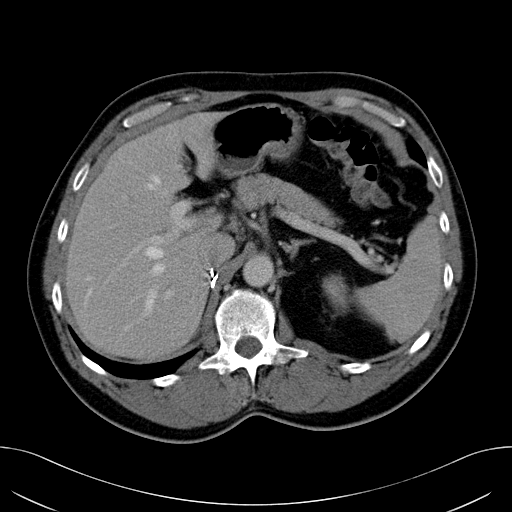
Picture 1: Contrast-enhanced CT (venous phase), axial slice, soft-tissue window.
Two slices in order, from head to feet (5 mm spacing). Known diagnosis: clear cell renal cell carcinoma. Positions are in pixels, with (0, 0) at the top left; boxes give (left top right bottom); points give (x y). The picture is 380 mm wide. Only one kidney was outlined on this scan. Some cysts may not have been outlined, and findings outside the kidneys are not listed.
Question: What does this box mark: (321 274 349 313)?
Answer: Left kidney, 31 × 19 mm.
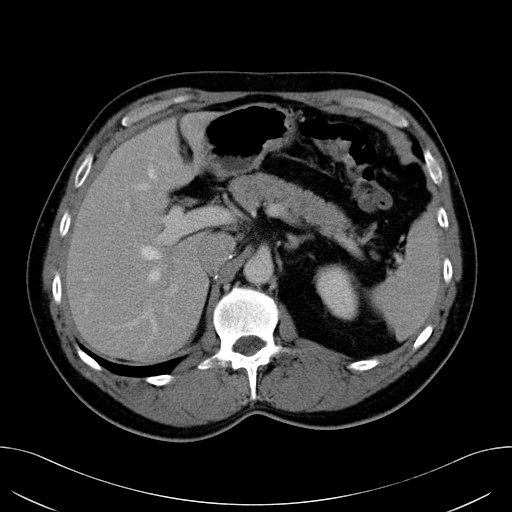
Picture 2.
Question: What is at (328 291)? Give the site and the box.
Answer: Left kidney, 46 × 30 mm; box (314 264 359 319).